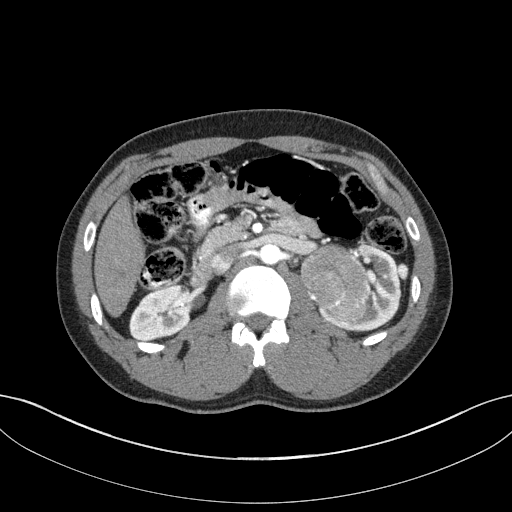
TECHNIQUE: Axial slice of an arterial-phase CT, soft-tissue window (W 400, L 40).
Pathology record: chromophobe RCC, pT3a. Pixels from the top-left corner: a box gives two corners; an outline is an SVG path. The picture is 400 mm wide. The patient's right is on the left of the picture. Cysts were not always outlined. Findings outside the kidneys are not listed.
FINDINGS:
1. The picture shows the right kidney, 57 × 37 mm; outline M180 285L181 292L189 290L192 296L191 309L187 323L172 334L153 339H138L133 337L130 329L131 317L143 297L157 290Z.
2. The picture shows a right renal cyst, 6 × 4 mm; box x1=181 y1=286 x2=186 y2=291.
3. A left renal mass is seen (64 × 46 mm); outline M329 244L340 246L351 252L364 267L367 291L362 317L354 320L338 317L319 306L311 297L301 277V265L306 256L320 247Z.
4. The left kidney is seen; outline M362 244L369 245L391 255L396 263L400 290L398 305L395 315L386 323L368 330H349L327 321L321 314L319 306L348 321H355L363 316L368 292V277L362 264L349 251Z.